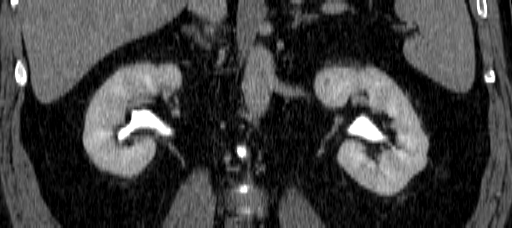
Delayed-phase CT, coronal reformat, soft-tissue window (W 450, L 110).
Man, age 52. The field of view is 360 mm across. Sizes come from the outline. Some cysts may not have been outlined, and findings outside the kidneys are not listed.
- Right kidney (part 1 of 2): 92 × 61 mm
- Right kidney (part 2 of 2): 4 × 3 mm
- Edge of the mass in the right kidney: 19 mm in long axis
- Left kidney (part 1 of 2): 12 × 6 mm
- Left kidney (part 2 of 2)
- Edge of the left renal cyst: 4 mm in long axis